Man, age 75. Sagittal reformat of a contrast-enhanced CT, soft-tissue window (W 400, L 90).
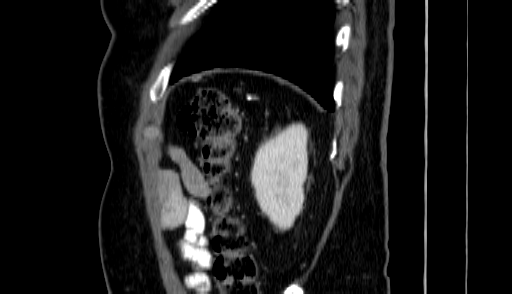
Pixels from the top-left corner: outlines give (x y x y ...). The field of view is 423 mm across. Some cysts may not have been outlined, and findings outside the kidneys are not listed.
FINDINGS: The picture shows the left kidney, 90 mm in long axis, averaging 190 HU; outline (290 124 302 124 308 134 307 174 303 185 302 208 288 229 278 229 261 211 256 199 251 177 253 162 262 143).